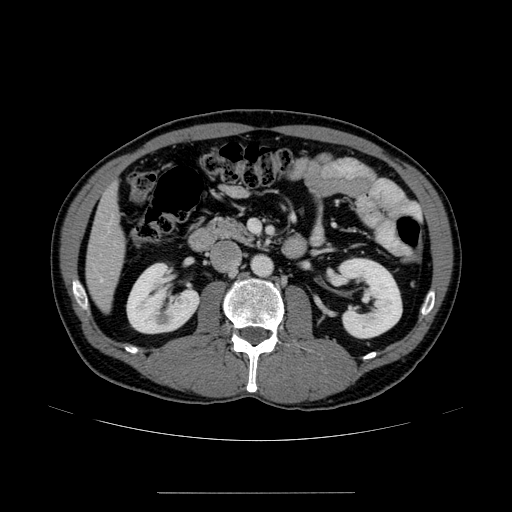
Axial slice of a contrast-enhanced CT, soft-tissue window (W 400, L 90).
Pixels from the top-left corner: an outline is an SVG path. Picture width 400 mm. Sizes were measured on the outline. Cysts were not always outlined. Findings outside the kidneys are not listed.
Right kidney: 59 × 55 mm; outline M164 262L172 266L177 275L173 294L184 289L179 281L186 280L197 292L199 302L193 315L180 327L167 332L143 333L133 329L129 322L127 300L138 276L149 266Z. The left kidney is seen (66 mm in long axis, averaging 190 HU); outline M353 257L371 259L387 268L396 281L402 301V312L397 324L385 332L367 339L349 335L344 328L341 318L349 304L359 305L362 312L368 310L361 300L362 290L354 291L350 298L337 293L338 290L350 291L362 285V283L357 284L351 281L347 284L337 286L338 265Z.